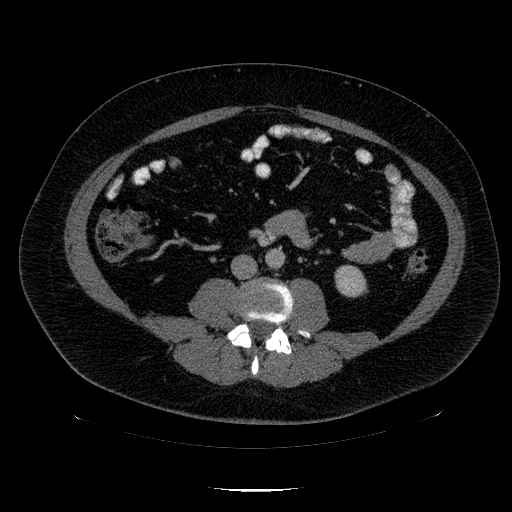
Picture 1: Axial slice of a contrast-enhanced CT, soft-tissue window (W 450, L 110).
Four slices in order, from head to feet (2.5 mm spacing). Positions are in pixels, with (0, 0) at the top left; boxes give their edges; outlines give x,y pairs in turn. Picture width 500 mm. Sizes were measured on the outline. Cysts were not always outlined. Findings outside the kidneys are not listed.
- Left kidney: 39 × 31 mm, mean 135 HU; outline (348,264,359,267,365,277,368,290,367,292,361,296,353,298,343,296,337,290,334,283,334,273,337,267)
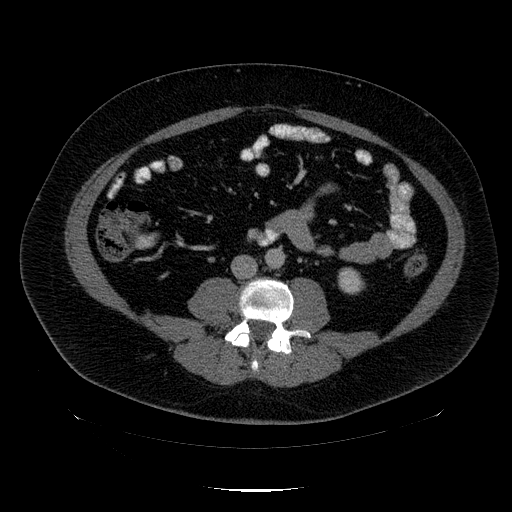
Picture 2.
- Left kidney: 31 × 26 mm, averaging 115 HU; outline (351,267,358,270,365,284,364,289,357,294,342,292,337,282,338,271,340,268)
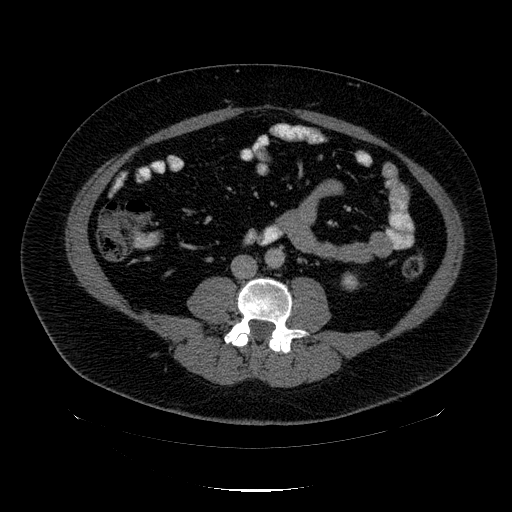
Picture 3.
- Left kidney: 20 × 18 mm, about 85 HU; outline (346,271,355,274,359,283,357,288,348,290,344,289,340,282,343,274)
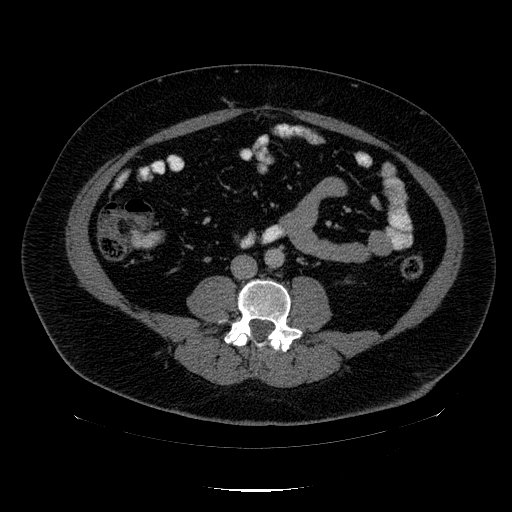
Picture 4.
- Left kidney: 6 × 4 mm; box (left=346, top=280, right=351, bottom=283)